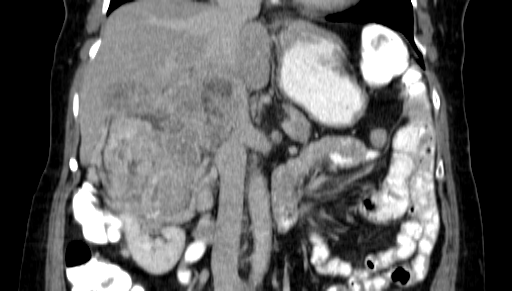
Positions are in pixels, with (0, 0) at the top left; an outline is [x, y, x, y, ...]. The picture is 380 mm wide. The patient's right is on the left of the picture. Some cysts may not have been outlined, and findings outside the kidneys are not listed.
The picture shows the right kidney, 54 × 45 mm; outline [121, 216, 133, 216, 148, 224, 158, 225, 177, 219, 184, 231, 185, 243, 181, 256, 174, 267, 162, 274, 153, 274, 138, 266, 131, 258, 125, 244]. A mass in the right kidney is seen (137 × 86 mm, about 115 HU); outline [199, 65, 225, 65, 242, 79, 247, 91, 245, 102, 237, 109, 224, 138, 212, 149, 203, 152, 187, 205, 181, 208, 174, 219, 158, 225, 133, 215, 119, 215, 108, 203, 109, 180, 103, 154, 112, 107, 133, 87, 160, 93].
The mass in the right kidney proved to be clear cell RCC.
Delayed-phase CT, coronal reformat, soft-tissue window (W 400, L 90).